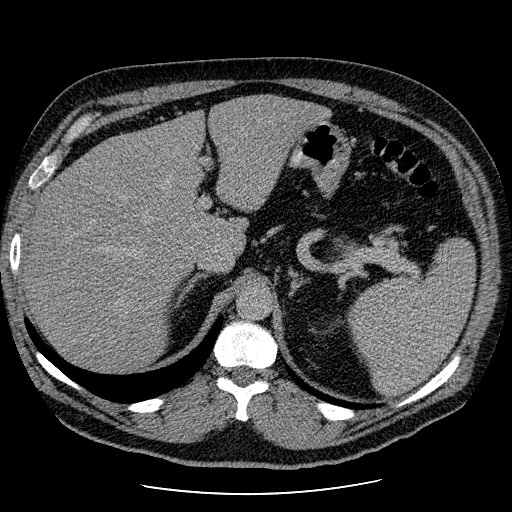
Delayed-phase CT, axial slice, soft-tissue window (W 360, L 60).
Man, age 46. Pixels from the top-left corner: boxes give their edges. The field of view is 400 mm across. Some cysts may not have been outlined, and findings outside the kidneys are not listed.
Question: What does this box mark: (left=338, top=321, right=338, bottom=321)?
Answer: Small part of the left kidney.